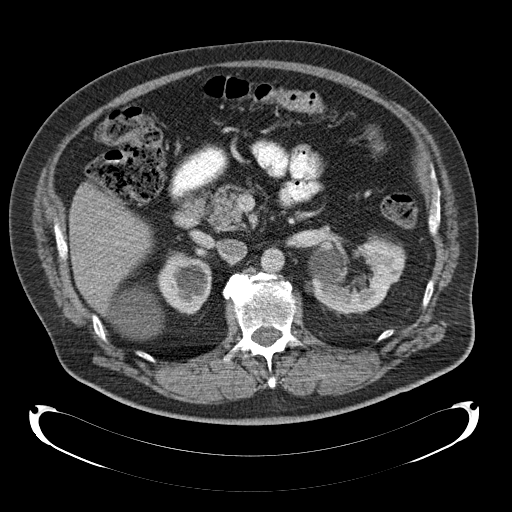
Picture 1: Venous-phase CT, axial slice, soft-tissue window.
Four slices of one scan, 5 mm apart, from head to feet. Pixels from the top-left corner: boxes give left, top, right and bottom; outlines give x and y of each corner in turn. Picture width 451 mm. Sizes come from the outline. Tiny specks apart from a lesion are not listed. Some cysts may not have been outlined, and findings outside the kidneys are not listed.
FINDINGS:
1. The picture shows a cyst in the right kidney, 53 × 47 mm; <outline>136 286 145 287 157 297 163 313 163 328 160 332 146 339 136 340 122 335 114 329 108 318 112 297 119 290</outline>.
2. The picture shows the right kidney, <outline>174 252 199 259 209 266 209 295 193 313 180 312 170 306 158 287 158 274 168 256</outline>.
3. Cyst in the upper pole of the right kidney: 30 mm in long axis; <outline>196 265 202 268 206 275 207 281 201 294 194 295 179 289 175 281 175 273 182 267</outline>.
4. A left renal cyst (part 1 of 2) is seen (9 × 8 mm); <box>305 283 313 291</box>.
5. A left renal cyst (part 2 of 2) is seen (36 × 33 mm); <outline>332 248 339 250 343 258 343 277 340 281 324 284 310 274 308 261 315 250</outline>.
6. Left kidney: <outline>370 235 386 238 394 244 401 244 405 256 404 268 398 280 391 285 384 298 377 306 364 312 345 314 336 312 325 306 314 295 312 282 313 278 325 285 340 282 344 278 344 258 340 249 344 250 349 261 346 264 347 268 344 281 341 284 344 287 350 284 355 278 363 274 367 276 371 272 362 256 353 257 353 250 358 245 366 241</outline>.
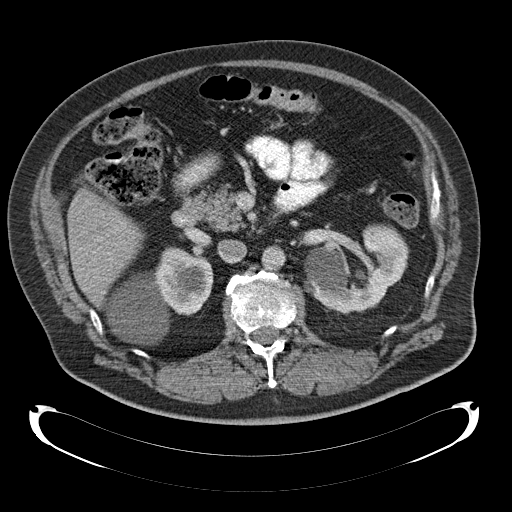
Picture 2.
FINDINGS:
1. Cyst in the right kidney: 67 mm in long axis; <outline>151 271 155 274 164 300 168 305 168 331 156 344 140 344 121 340 112 333 107 323 104 306 107 298 130 276</outline>.
2. Right kidney: <outline>169 247 203 257 211 267 213 280 209 296 197 312 188 315 175 312 169 306 157 281 155 269 162 251</outline>.
3. The picture shows a cyst in the upper pole of the right kidney, 26 × 23 mm; <outline>197 267 203 273 202 289 189 291 184 289 178 283 177 277 178 273 187 268</outline>.
4. The picture shows a left renal cyst, 47 mm in long axis; <outline>325 247 340 251 345 260 346 272 348 275 346 277 346 285 340 289 324 290 320 289 318 285 312 282 313 290 312 293 305 290 304 286 307 280 305 269 305 261 310 250 315 248</outline>.
5. The left kidney (part 1 of 2) is seen; <outline>336 246 341 248 345 256 349 275 347 272 345 260</outline>.
6. Left kidney (part 2 of 2): <outline>380 224 392 227 404 238 409 250 407 265 401 278 387 288 376 306 360 312 344 313 330 309 314 298 312 283 324 290 340 290 346 285 349 289 353 283 363 287 356 273 359 270 366 276 368 270 358 256 344 244 351 239 363 248 362 234 365 227</outline>.
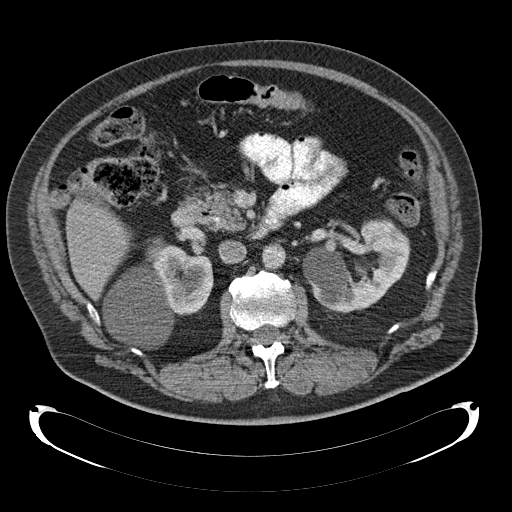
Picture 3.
FINDINGS:
1. Cyst in the right kidney: 76 mm in long axis; <outline>141 264 151 265 162 277 174 314 168 338 162 345 150 349 128 346 112 337 104 323 102 311 104 297 112 284 129 268</outline>.
2. The picture shows the right kidney, <outline>153 238 162 238 165 243 179 247 188 256 209 258 213 283 207 300 196 312 178 314 170 307 162 278 146 260 147 247</outline>.
3. The picture shows the outer part of the cyst in the upper pole of the right kidney, 17 × 14 mm; <outline>193 271 197 272 199 277 195 287 190 289 187 287 191 286 191 284 184 283 183 278 187 273</outline>.
4. Left renal cyst or adjoining cysts: 57 × 38 mm; <outline>324 247 340 253 349 273 347 283 352 291 352 300 332 305 320 300 318 287 304 274 303 261 310 250</outline>.
5. The left kidney is seen; <outline>377 219 391 221 409 239 409 258 404 272 384 295 371 305 361 309 340 312 324 306 313 296 311 283 318 288 319 300 325 304 333 306 342 301 352 300 353 291 347 283 350 275 353 282 358 281 361 278 355 268 356 262 367 266 366 275 371 277 370 265 377 266 376 252 371 251 360 255 342 244 347 238 354 239 353 234 359 233 364 221</outline>.
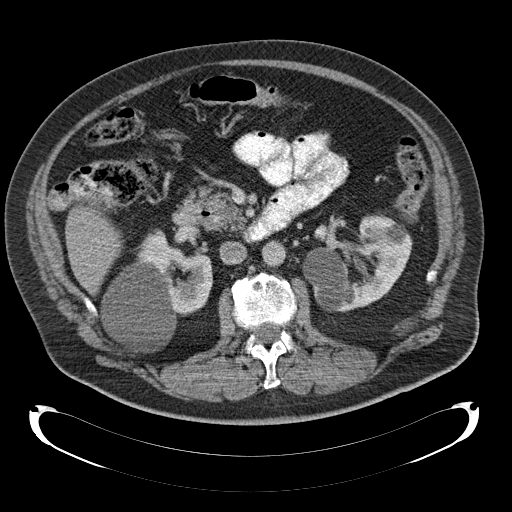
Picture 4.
FINDINGS:
1. The picture shows a cyst in the right kidney, 82 × 65 mm; <outline>137 261 150 262 169 284 175 313 173 334 167 344 151 352 128 350 107 334 101 320 101 301 108 287 123 267</outline>.
2. The picture shows the right kidney, <outline>160 230 168 243 180 249 185 256 200 254 209 257 212 284 207 300 197 310 185 314 176 313 169 284 150 262 137 260 139 247 149 233</outline>.
3. The picture shows the left kidney (part 1 of 2), <box>313 285 317 297</box>.
4. The picture shows the left kidney (part 2 of 2), <outline>380 215 390 218 395 223 386 229 388 240 401 243 407 233 411 239 409 258 403 271 379 299 366 306 344 312 337 311 354 298 349 281 357 282 363 278 352 256 347 261 340 243 347 241 359 243 357 234 360 222 365 216</outline>.
5. Left renal cyst or adjoining cysts: 59 × 38 mm; <outline>319 247 338 254 346 267 354 295 350 303 344 304 335 311 326 310 316 299 317 288 305 277 303 270 307 253</outline>.
6. The edge of the mass in the left kidney is seen (19 mm in long axis); <outline>396 224 404 227 406 232 402 243 394 243 388 240 386 234 387 227</outline>.